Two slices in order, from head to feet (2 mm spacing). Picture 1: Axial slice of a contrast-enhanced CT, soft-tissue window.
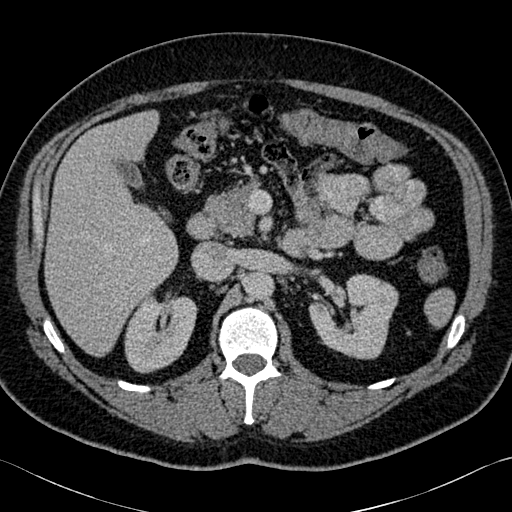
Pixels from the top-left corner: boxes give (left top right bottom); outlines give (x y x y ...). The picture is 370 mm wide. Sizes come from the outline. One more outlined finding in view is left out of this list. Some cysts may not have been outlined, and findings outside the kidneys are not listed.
Right kidney: 66 × 45 mm; outline (150 296 159 302 168 297 190 298 196 306 196 317 183 352 154 371 136 371 127 359 125 339 136 310). The picture shows the left kidney, outline (358 274 373 276 389 283 398 293 398 301 388 321 384 345 380 354 373 358 349 356 325 345 314 328 309 313 310 303 321 302 328 306 337 326 343 327 351 322 353 313 361 308 350 303 347 282 352 276).
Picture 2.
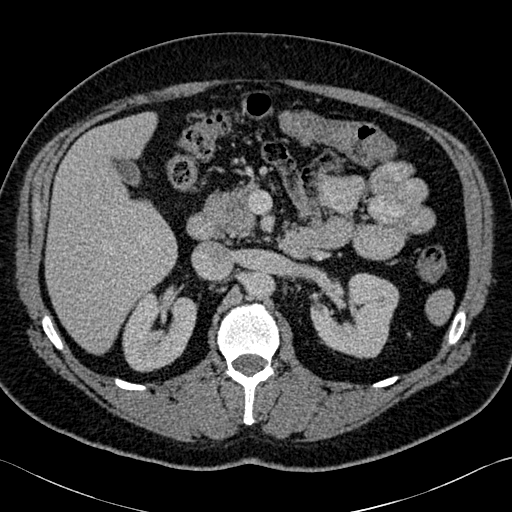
The right kidney is seen (65 × 47 mm); outline (149 294 158 299 171 295 190 299 196 306 196 318 182 354 152 371 142 372 132 368 123 350 123 334 139 301). The picture shows a left renal cyst, 8 mm in long axis; box (313 303 322 310). The picture shows the left kidney, outline (360 273 388 281 399 294 385 343 374 357 357 357 329 348 323 343 310 316 311 305 318 302 331 310 337 323 353 322 353 313 359 307 349 301 348 283 351 277).